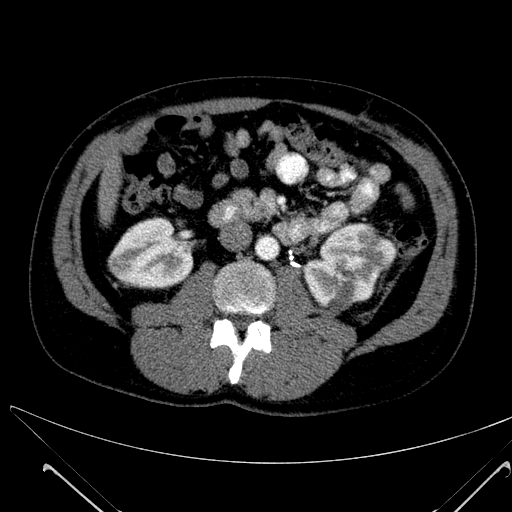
Axial slice of a contrast-enhanced CT, soft-tissue window.
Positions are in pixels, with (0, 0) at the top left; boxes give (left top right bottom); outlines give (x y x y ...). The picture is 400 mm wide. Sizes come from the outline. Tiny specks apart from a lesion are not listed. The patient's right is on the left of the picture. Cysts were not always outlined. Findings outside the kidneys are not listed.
The picture shows the right kidney, 67 × 58 mm; outline (155 217 165 218 174 225 178 222 182 223 184 234 192 246 193 263 189 275 180 282 163 288 151 289 127 285 115 277 129 271 132 266 123 255 109 255 127 228 140 221). The picture shows a cyst in the left kidney (no. 1), 23 × 12 mm; outline (348 290 352 292 350 304 348 307 336 311 327 306 329 300 339 296 343 291). The picture shows the outer part of the cyst in the left kidney (no. 2), 8 mm in long axis; box (337 260 345 266). The left kidney is seen (76 mm in long axis); outline (349 224 368 224 393 242 396 250 395 258 377 279 369 299 351 303 353 292 348 289 329 300 326 306 313 298 303 269 307 261 319 257 321 247 331 233).